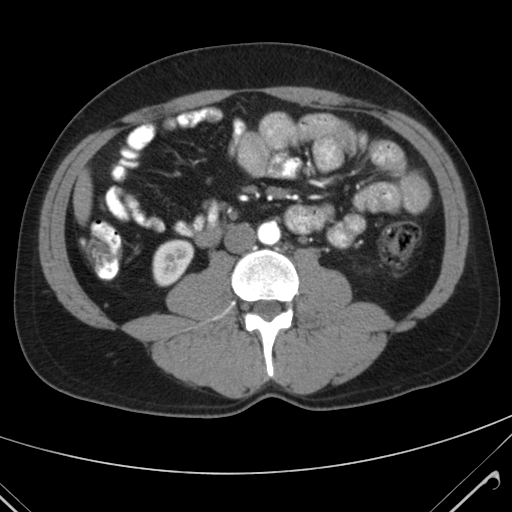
Picture 1: Axial slice of an arterial-phase CT, soft-tissue window, mean of 3 thin slices.
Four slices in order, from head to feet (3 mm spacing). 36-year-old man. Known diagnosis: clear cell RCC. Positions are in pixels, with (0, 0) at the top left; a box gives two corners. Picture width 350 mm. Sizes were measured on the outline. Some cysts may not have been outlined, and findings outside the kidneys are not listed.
FINDINGS: The picture shows the right kidney, 36 × 24 mm; box x1=152 y1=239 x2=193 y2=285.
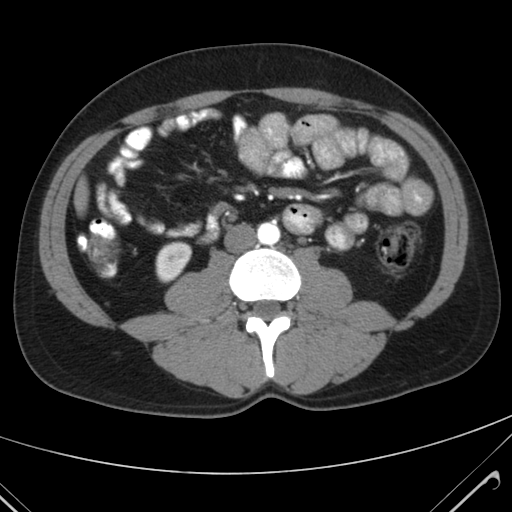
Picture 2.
FINDINGS: The picture shows the right kidney, 31 × 21 mm; box x1=156 y1=241 x2=191 y2=282.
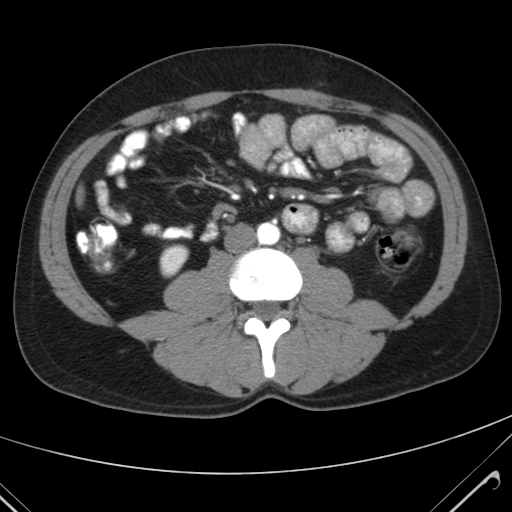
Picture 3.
FINDINGS: The right kidney is seen (25 × 17 mm); box x1=159 y1=245 x2=188 y2=277.
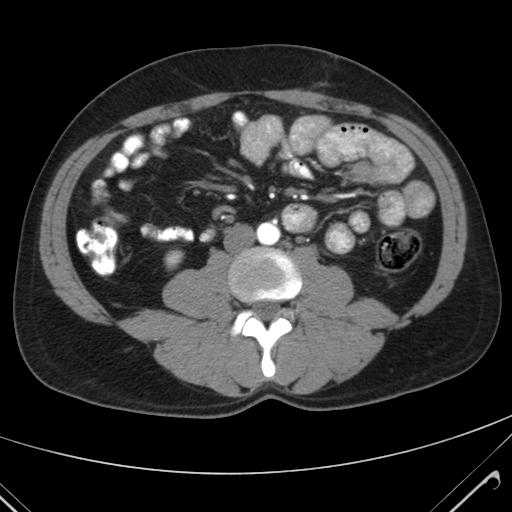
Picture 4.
FINDINGS: Right kidney: 14 mm in long axis; box x1=166 y1=250 x2=182 y2=267.